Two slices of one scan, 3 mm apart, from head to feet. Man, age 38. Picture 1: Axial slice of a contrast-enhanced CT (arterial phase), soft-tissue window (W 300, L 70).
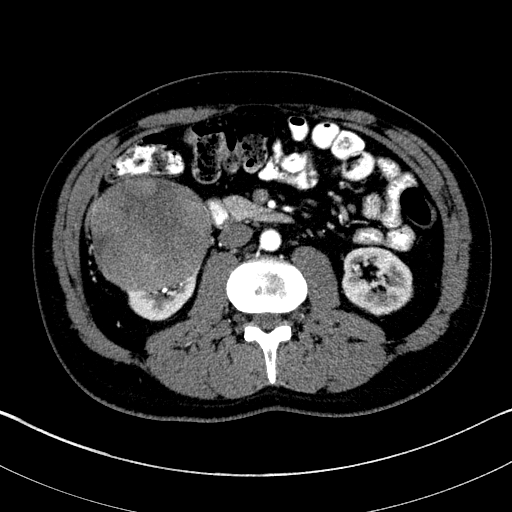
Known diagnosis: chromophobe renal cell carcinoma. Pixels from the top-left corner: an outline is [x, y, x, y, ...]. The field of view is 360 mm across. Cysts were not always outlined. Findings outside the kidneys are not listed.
- Mass in the right kidney: 90 × 81 mm, about 55 HU; outline [162, 178, 180, 184, 201, 198, 208, 211, 211, 241, 201, 266, 175, 287, 162, 287, 154, 291, 124, 290, 109, 281, 98, 268, 90, 249, 93, 240, 86, 220, 88, 210, 103, 191, 127, 179]
- Right kidney: outline [197, 272, 194, 289, 188, 301, 165, 319, 144, 318, 135, 314, 129, 305, 126, 291, 154, 292, 162, 288, 175, 288]
- Left kidney: 54 × 44 mm; outline [377, 247, 398, 257, 410, 270, 412, 277, 410, 299, 398, 308, 383, 314, 374, 314, 350, 301, 342, 286, 344, 259, 357, 248]
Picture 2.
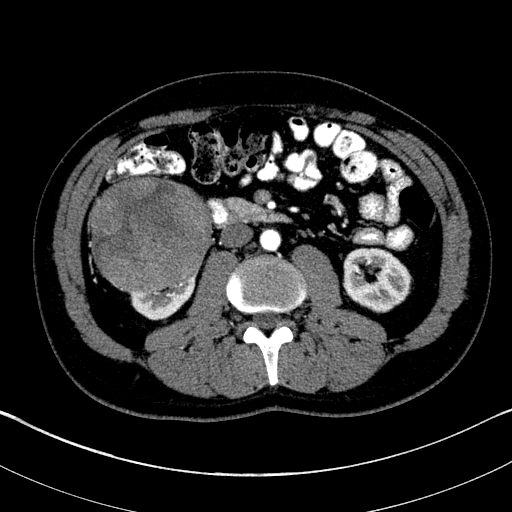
- Mass in the right kidney: 89 mm in long axis, about 55 HU; outline [130, 178, 164, 178, 183, 184, 203, 199, 211, 223, 212, 241, 197, 272, 173, 288, 129, 292, 117, 288, 101, 275, 92, 254, 92, 234, 88, 221, 95, 200, 113, 184]
- Right kidney: outline [195, 275, 190, 298, 170, 316, 149, 319, 131, 304, 129, 293, 173, 289]
- Left kidney: 51 × 41 mm; outline [359, 248, 377, 248, 396, 258, 410, 275, 409, 291, 404, 300, 380, 311, 355, 301, 343, 285, 343, 266, 348, 254]